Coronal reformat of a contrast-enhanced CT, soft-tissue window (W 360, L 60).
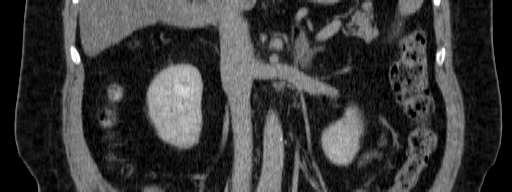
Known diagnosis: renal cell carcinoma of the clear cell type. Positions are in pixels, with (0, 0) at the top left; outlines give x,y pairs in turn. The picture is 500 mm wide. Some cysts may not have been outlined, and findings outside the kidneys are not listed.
| Finding | Details | Position |
|---|---|---|
| Right kidney | 8.4 cm in long axis, about 115 HU | outline (169,64,191,64,200,73,202,124,197,142,189,147,176,147,164,142,148,115,148,87,155,74) |
| Left kidney | 6.2 cm in long axis, about 95 HU | outline (348,105,355,105,361,113,363,124,359,150,351,163,337,165,323,153,321,136,327,125,342,117) |